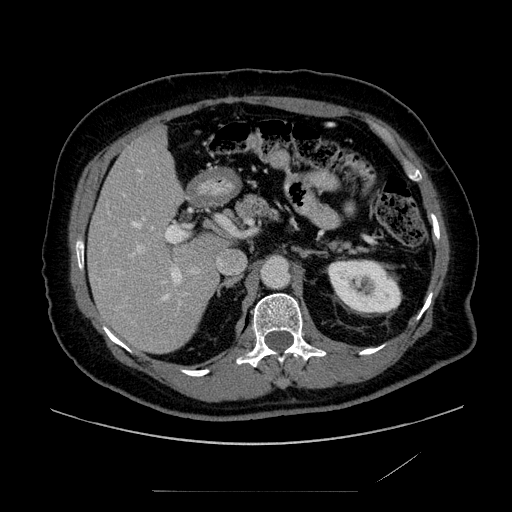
Picture 1: Contrast-enhanced CT, axial slice, soft-tissue window (W 400, L 90).
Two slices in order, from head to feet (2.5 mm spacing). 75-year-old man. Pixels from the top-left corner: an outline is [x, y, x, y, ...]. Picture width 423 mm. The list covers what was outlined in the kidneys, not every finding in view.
FINDINGS: The picture shows the left kidney, 67 × 46 mm; outline [362, 259, 381, 263, 397, 281, 401, 292, 397, 308, 385, 312, 351, 310, 340, 300, 332, 287, 328, 273, 330, 263].
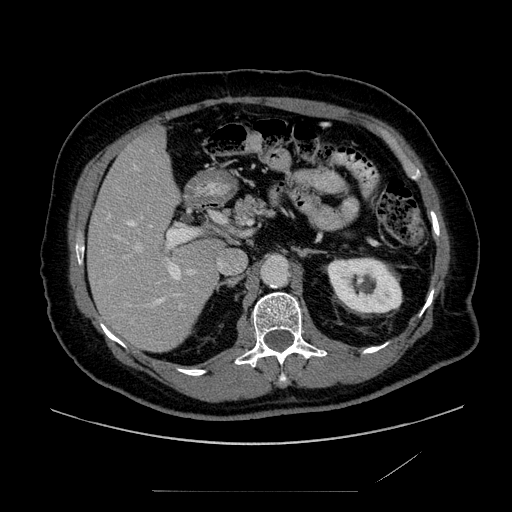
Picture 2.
FINDINGS: The left kidney is seen (68 × 48 mm); outline [372, 258, 384, 262, 398, 280, 402, 293, 398, 308, 380, 313, 350, 310, 338, 299, 330, 283, 327, 269, 330, 262].